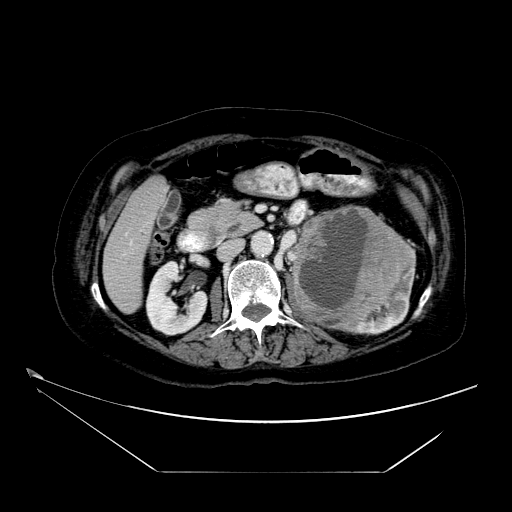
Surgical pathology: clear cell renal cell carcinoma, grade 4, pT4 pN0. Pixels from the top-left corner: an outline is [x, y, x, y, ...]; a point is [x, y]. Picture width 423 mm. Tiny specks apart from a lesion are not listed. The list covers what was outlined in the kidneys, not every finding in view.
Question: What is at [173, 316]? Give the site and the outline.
Answer: Right kidney, 62 mm in long axis; outline [168, 261, 174, 261, 178, 265, 181, 278, 173, 282, 167, 294, 180, 310, 182, 310, 191, 295, 189, 291, 180, 294, 178, 293, 187, 279, 205, 292, 207, 300, 201, 319, 196, 325, 181, 333, 170, 335, 153, 328, 147, 316, 145, 305, 154, 274].
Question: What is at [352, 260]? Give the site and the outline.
Answer: Region outlined for the mass in the left kidney; outline [347, 205, 368, 208, 398, 232, 415, 255, 415, 265, 399, 282, 388, 305, 370, 315, 354, 332, 323, 327, 301, 318, 295, 306, 291, 252, 301, 237, 304, 222, 320, 212].
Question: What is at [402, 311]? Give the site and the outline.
Answer: Left kidney; outline [414, 267, 408, 311, 404, 319, 377, 334, 356, 332, 360, 324, 370, 315, 388, 305, 399, 283].
Axial slice of a contrast-enhanced CT, soft-tissue window.